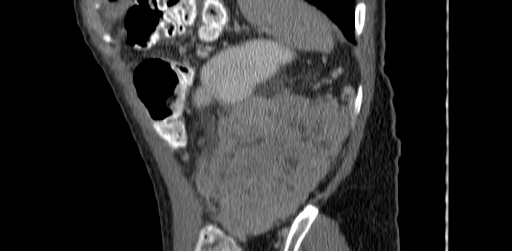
Sagittal reformat of a contrast-enhanced CT (delayed phase), soft-tissue window (W 450, L 110).
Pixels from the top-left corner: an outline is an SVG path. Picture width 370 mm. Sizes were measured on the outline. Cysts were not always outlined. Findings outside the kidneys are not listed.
- Left kidney: 8.4 × 4.0 cm, mean 150 HU; outline M250 38H270L294 50L296 56L291 63L280 68L266 82L257 85L253 94L236 103L196 108L192 104L191 97L199 82V69L221 48Z
- Tumor in the left kidney: 12.6 × 8.9 cm, averaging 80 HU; outline M281 87H290L296 93L311 98L325 95L344 104L350 122L346 139L331 170L313 191L310 192L296 212L280 220L273 229L265 233L240 238L227 233L218 222L216 204L206 202L198 196L192 176L195 161L201 150L197 140L199 137L213 134L218 114L221 113L223 106L236 103L254 93H271Z
Pathology of the tumor in the left kidney: clear cell renal cell carcinoma.